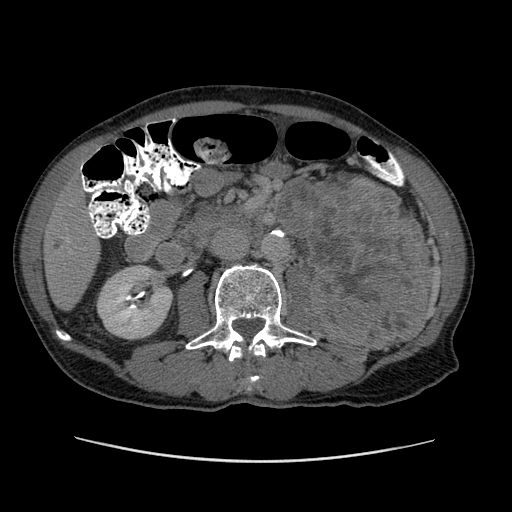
Axial slice of a delayed-phase CT, soft-tissue window (W 450, L 110).
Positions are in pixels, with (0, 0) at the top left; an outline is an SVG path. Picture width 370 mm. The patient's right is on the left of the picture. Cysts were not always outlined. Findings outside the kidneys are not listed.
- Right kidney: 57 × 52 mm, averaging 150 HU; outline M130 266H147L160 272L171 292L172 298L166 317L154 333L145 337H119L107 331L99 317V294L107 279L118 271Z
- Tumor in the left kidney: 146 mm in long axis, mean 70 HU; outline M355 175H363L392 189L401 197L403 207L421 225L424 240L432 248L431 262L437 276V294L431 316L415 337L385 350H370L361 346L331 340L326 336L318 318L310 308L307 289L309 272L304 266L295 239L287 234L278 222L273 211L275 195L293 178L300 176L308 178L311 182H317L326 178L344 180Z
The tumor in the left kidney proved to be clear cell RCC.